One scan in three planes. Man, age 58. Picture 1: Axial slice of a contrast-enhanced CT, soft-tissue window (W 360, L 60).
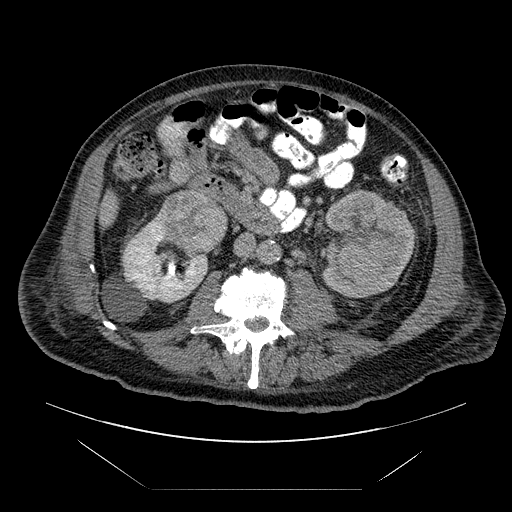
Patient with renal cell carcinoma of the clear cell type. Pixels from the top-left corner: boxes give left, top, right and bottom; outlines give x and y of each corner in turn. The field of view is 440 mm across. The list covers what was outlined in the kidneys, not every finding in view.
FINDINGS:
1. The picture shows a right renal cyst, 44 × 38 mm; <outline>115 276 133 281 146 299 147 308 144 314 133 321 119 321 109 318 102 301 102 287 106 279</outline>.
2. The picture shows the right kidney, <outline>158 213 167 242 190 255 207 252 208 268 202 281 187 297 172 303 147 299 133 281 124 278 121 255 129 239</outline>.
3. The picture shows a mass in the right kidney, 62 × 52 mm; <outline>187 189 202 193 219 204 227 217 227 228 220 243 209 251 191 254 167 242 159 214 166 196</outline>.
4. The left kidney is seen; <outline>360 189 374 192 384 200 374 218 371 217 369 222 364 222 362 218 359 225 343 237 336 262 340 273 366 297 353 298 330 289 322 277 332 238 340 235 327 225 326 213 332 203</outline>.
5. Left renal cyst (no. 1): 84 × 62 mm; <outline>385 201 405 211 414 229 414 246 396 284 386 291 367 296 361 294 342 276 338 268 337 255 343 237 359 225 362 218 364 223 369 222 371 217 374 218 375 212</outline>.
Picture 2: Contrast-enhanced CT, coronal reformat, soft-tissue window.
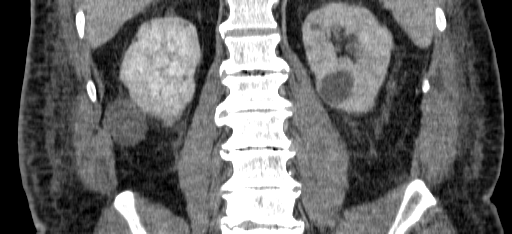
FINDINGS:
1. A right renal cyst is seen (43 × 38 mm); <outline>119 98 126 98 136 103 146 117 147 127 144 137 133 145 123 146 118 144 104 128 102 123 107 105</outline>.
2. The picture shows the right kidney, 99 × 68 mm; <outline>173 12 195 25 202 55 195 68 193 97 180 119 171 126 166 126 159 120 146 116 141 107 129 99 119 73 122 56 139 26 153 17</outline>.
3. Left renal cyst (no. 2): 9 × 6 mm; <box>311 23 320 29</box>.
4. The edge of the left renal cyst (no. 1) is seen (35 mm in long axis); <outline>340 70 346 70 353 76 353 86 349 97 334 107 326 104 320 98 318 92 321 80 329 73</outline>.
5. The picture shows the left kidney, 102 × 77 mm; <outline>338 0 359 3 372 12 392 35 394 48 387 74 372 109 365 113 350 114 335 107 347 100 352 93 354 75 346 70 328 73 321 79 318 90 316 88 315 77 307 63 301 29 309 12 323 3</outline>.
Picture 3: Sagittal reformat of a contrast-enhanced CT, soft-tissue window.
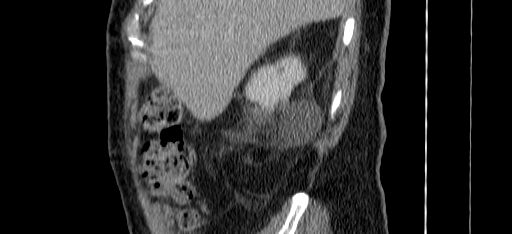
FINDINGS:
1. The picture shows the right kidney, <outline>287 52 298 54 306 66 306 78 292 91 287 104 275 114 274 118 260 125 251 119 251 105 243 92 251 70 264 63 276 61</outline>.
2. Right renal cyst: 45 mm in long axis; <outline>301 98 313 100 320 108 322 115 321 125 315 137 300 146 285 144 279 135 278 127 279 115 283 107 288 103</outline>.
Whole right renal cyst: 44 × 38 × 42 mm (long axis, short axis, height); volume about 33 mL.